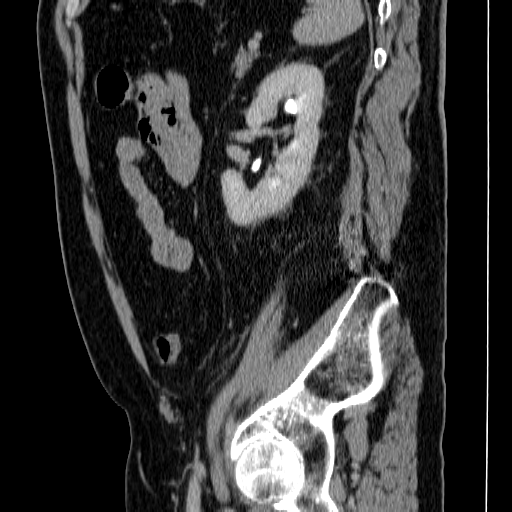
Sagittal reformat of a contrast-enhanced CT (delayed phase), soft-tissue window (W 350, L 50).
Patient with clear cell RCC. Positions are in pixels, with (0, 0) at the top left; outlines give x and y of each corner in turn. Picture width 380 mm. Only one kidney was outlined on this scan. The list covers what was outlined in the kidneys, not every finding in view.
Left kidney: about 110 HU; <outline>292 62 315 65 322 73 324 100 318 122 319 138 307 180 289 206 279 214 264 218 254 225 236 225 228 217 222 198 220 182 222 173 229 167 237 169 247 159 253 161 260 156 262 161 258 171 252 171 249 164 242 170 245 180 251 188 264 175 269 162 275 160 272 154 273 138 265 134 251 142 245 137 244 130 248 127 245 111 256 96 261 81 279 65</outline>.